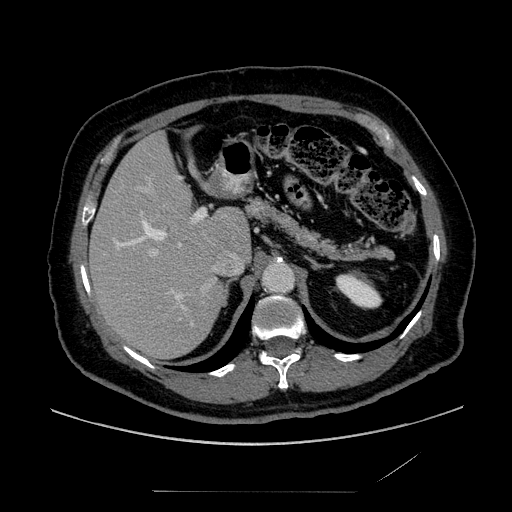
Axial slice of a contrast-enhanced CT, soft-tissue window (W 400, L 90).
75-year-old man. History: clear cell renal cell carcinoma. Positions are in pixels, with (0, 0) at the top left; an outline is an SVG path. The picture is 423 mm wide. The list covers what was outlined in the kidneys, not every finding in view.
Left kidney: 4.3 × 2.3 cm, mean 175 HU; outline M343 273H350L360 278L369 281L379 292L382 300L379 307L374 308H362L353 304L337 287L336 284V277Z.